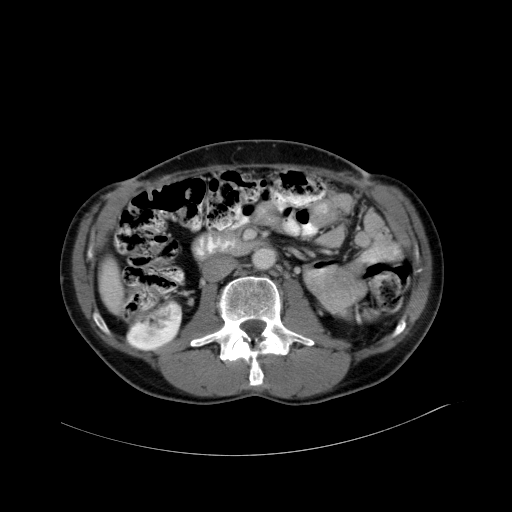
Picture 1: Contrast-enhanced CT (venous phase), axial slice, soft-tissue window (W 400, L 90).
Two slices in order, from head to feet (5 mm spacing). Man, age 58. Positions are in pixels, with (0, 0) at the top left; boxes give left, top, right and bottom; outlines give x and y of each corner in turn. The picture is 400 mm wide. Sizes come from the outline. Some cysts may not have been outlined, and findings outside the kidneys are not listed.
The right kidney is seen (49 mm in long axis); <outline>173 302 180 306 180 326 176 336 153 349 134 347 128 341 127 334 135 322 142 320 163 304</outline>. Left kidney: 9 × 6 mm; <box>368 311 377 321</box>.
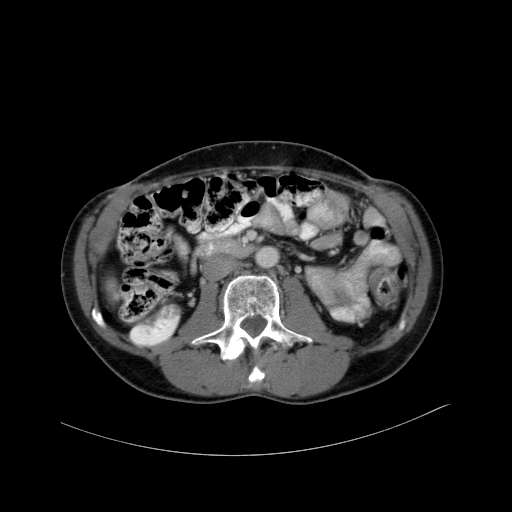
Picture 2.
Right kidney: 45 × 22 mm; <outline>172 305 180 309 179 322 170 338 149 347 133 343 130 333 133 326 146 322 163 306</outline>.